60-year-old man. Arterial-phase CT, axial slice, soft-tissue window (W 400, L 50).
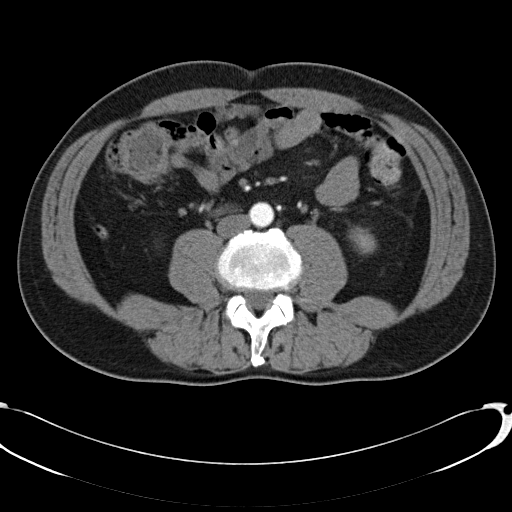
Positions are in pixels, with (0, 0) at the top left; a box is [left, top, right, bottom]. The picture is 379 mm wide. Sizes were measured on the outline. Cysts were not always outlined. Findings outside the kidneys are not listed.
- Left kidney: 2.3 × 1.6 cm; box [349, 227, 376, 253]